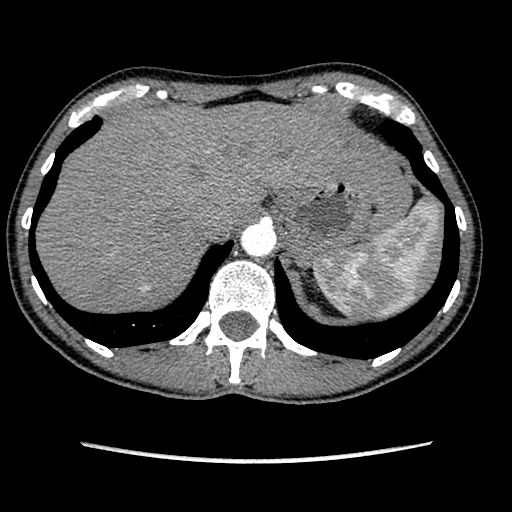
Arterial-phase CT, axial slice, soft-tissue window (W 350, L 50).
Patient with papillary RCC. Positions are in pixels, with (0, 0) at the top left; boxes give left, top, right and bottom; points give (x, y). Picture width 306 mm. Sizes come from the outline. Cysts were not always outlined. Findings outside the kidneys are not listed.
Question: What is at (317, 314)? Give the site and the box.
Answer: Left kidney, 1.1 cm in long axis, averaging 60 HU; <box>307 305 321 319</box>.